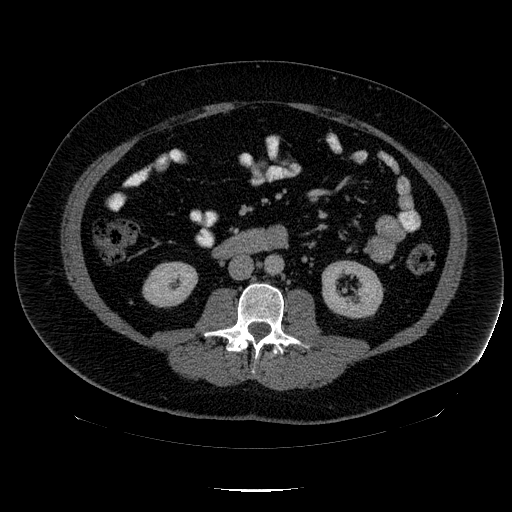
Picture 1: Contrast-enhanced CT, axial slice, soft-tissue window (W 450, L 110).
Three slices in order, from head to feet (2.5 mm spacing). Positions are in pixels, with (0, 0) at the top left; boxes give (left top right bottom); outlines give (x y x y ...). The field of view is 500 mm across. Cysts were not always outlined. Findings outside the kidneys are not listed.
Right kidney: 58 × 45 mm, averaging 135 HU; outline (179 261 194 267 197 275 196 284 187 299 176 306 154 306 143 296 142 288 145 280 158 264). The left kidney is seen (66 mm in long axis, about 135 HU); outline (339 260 352 260 375 272 383 291 382 302 373 316 350 318 329 309 321 292 321 277 327 265). A cyst in the lower pole of the left kidney is seen (9 mm in long axis); box (351 297 359 303).
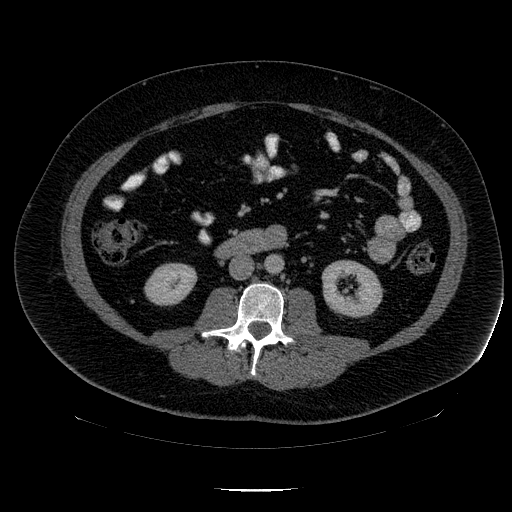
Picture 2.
The picture shows the right kidney, 55 × 41 mm, averaging 135 HU; outline (179 263 193 267 196 273 196 282 180 302 161 306 151 302 145 295 144 288 146 281 161 264). The picture shows the left kidney, 65 mm in long axis, about 130 HU; outline (338 260 352 260 372 270 382 287 382 298 372 314 353 317 330 309 323 297 321 278 327 265).
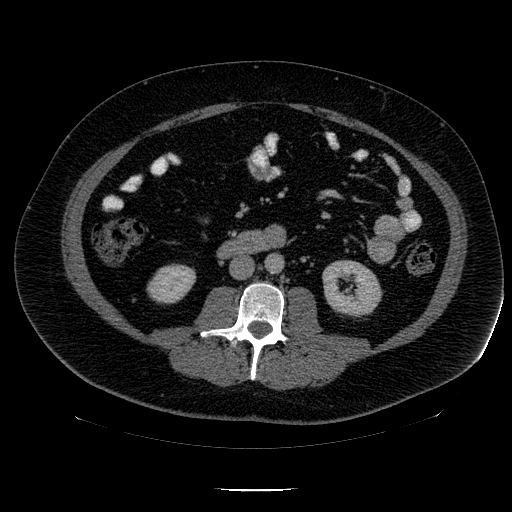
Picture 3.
The right kidney is seen (52 mm in long axis, averaging 135 HU); outline (168 264 182 264 193 268 196 279 187 294 178 302 162 304 155 302 148 296 146 290 148 281 158 268). Left kidney: 64 × 53 mm, mean 130 HU; outline (337 260 352 260 371 270 382 291 377 306 372 313 361 316 334 312 324 296 323 269).